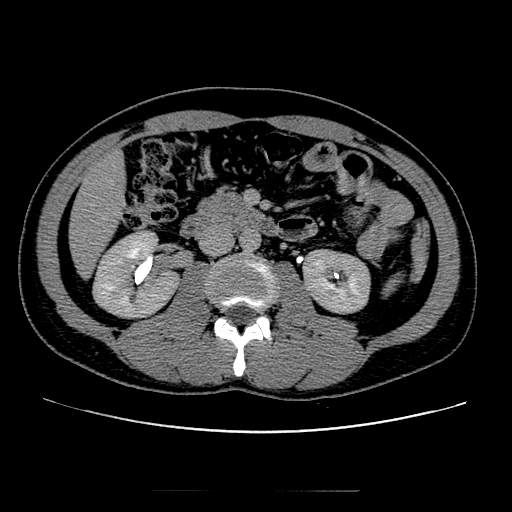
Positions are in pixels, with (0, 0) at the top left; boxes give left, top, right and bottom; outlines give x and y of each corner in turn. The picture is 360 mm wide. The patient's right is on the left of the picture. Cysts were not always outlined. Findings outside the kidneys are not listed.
- Cyst in the middle part of the right kidney: 6 mm in long axis; <box>130 295 135 302</box>
- Right kidney: 66 × 57 mm; <outline>146 229 154 231 162 252 179 275 174 293 155 314 146 317 130 319 109 313 95 303 92 294 99 260 113 243 132 232</outline>
- Left kidney: 55 mm in long axis; <outline>318 248 329 248 362 260 370 277 366 305 353 313 339 314 323 308 311 298 305 288 302 269 308 252</outline>
Delayed-phase CT, axial slice, soft-tissue window (W 300, L 70).